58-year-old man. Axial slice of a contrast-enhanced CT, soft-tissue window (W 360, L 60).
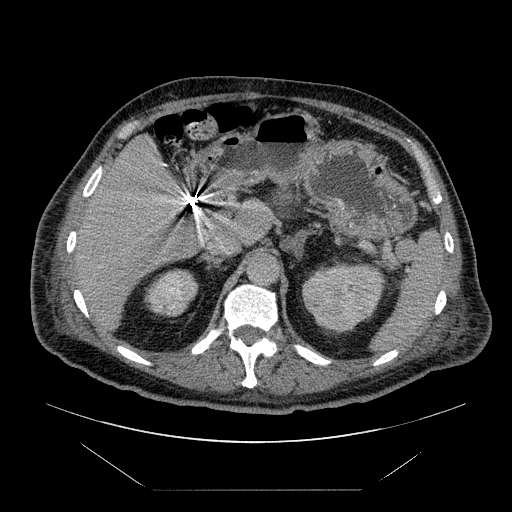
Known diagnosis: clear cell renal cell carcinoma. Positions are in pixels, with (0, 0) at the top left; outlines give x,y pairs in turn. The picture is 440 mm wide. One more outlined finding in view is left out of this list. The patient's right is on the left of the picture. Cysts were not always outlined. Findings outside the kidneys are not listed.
[{"finding": "right kidney", "details": "49 × 39 mm, about 105 HU", "outline": "(176,269,190,272,198,286,194,298,189,302,185,311,176,316,169,317,156,314,148,310,144,302,145,289,155,278,162,273)"}, {"finding": "left kidney", "details": "74 × 59 mm, averaging 100 HU", "outline": "(335,264,371,264,380,269,385,280,373,316,345,332,334,332,317,325,306,309,302,296,302,285,312,271)"}]